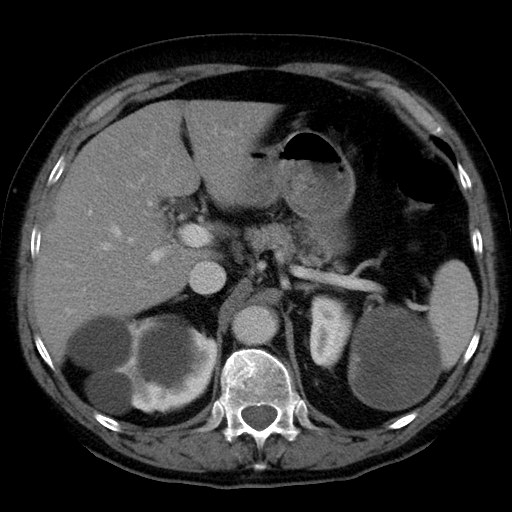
Venous-phase CT, axial slice, soft-tissue window (W 450, L 110).
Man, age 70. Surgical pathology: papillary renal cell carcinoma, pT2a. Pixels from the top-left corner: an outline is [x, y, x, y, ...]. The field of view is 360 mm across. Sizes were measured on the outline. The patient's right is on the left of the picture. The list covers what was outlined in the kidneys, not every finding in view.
[{"finding": "right renal cyst (part 1 of 2)", "details": "71 mm in long axis, mean 15 HU", "outline": "[99, 316, 110, 316, 127, 321, 133, 339, 131, 355, 128, 362, 119, 369, 131, 379, 133, 394, 128, 409, 118, 414, 97, 409, 88, 398, 85, 388, 86, 380, 94, 371, 77, 364, 67, 353, 67, 340, 70, 334, 84, 321]"}, {"finding": "right renal cyst (part 2 of 2)", "details": "51 × 42 mm", "outline": "[165, 315, 176, 316, 191, 326, 195, 347, 191, 372, 182, 382, 169, 387, 145, 380, 136, 364, 138, 339, 151, 318]"}, {"finding": "right kidney", "outline": "[151, 318, 137, 339, 135, 365, 145, 380, 167, 388, 182, 382, 193, 369, 196, 347, 192, 327, 213, 339, 217, 347, 217, 357, 202, 396, 169, 412, 148, 413, 131, 406, 133, 381, 127, 373, 119, 369, 128, 362, 132, 352, 134, 339, 129, 321]"}, {"finding": "left kidney", "details": "53 × 31 mm, averaging 175 HU", "outline": "[317, 295, 330, 296, 342, 301, 352, 316, 352, 329, 337, 362, 329, 368, 315, 364, 309, 351, 310, 308, 312, 299]"}, {"finding": "mass in the left kidney", "details": "76 mm in long axis, averaging 30 HU", "outline": "[386, 304, 410, 310, 427, 320, 435, 337, 441, 372, 429, 394, 397, 410, 380, 409, 363, 402, 353, 394, 348, 378, 354, 327, 366, 309]"}]